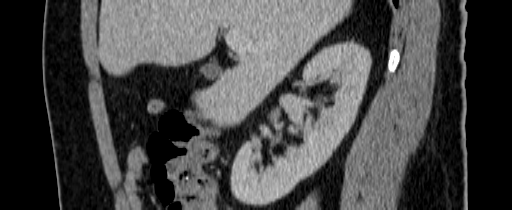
Contrast-enhanced CT, sagittal reformat, soft-tissue window (W 350, L 50).
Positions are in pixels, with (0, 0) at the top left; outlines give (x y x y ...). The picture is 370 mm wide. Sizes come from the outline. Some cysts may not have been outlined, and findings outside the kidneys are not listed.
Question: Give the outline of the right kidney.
Answer: Outline (352 41 361 44 368 50 372 62 353 123 324 165 301 180 290 192 264 206 253 206 239 200 233 195 230 178 233 161 243 144 248 141 256 141 259 143 256 167 264 168 271 165 274 158 283 154 287 144 301 142 300 136 291 134 288 131 292 122 284 111 280 111 278 123 273 123 270 114 284 94 298 93 299 86 295 84 302 78 303 69 308 61 331 44), mean 90 HU.